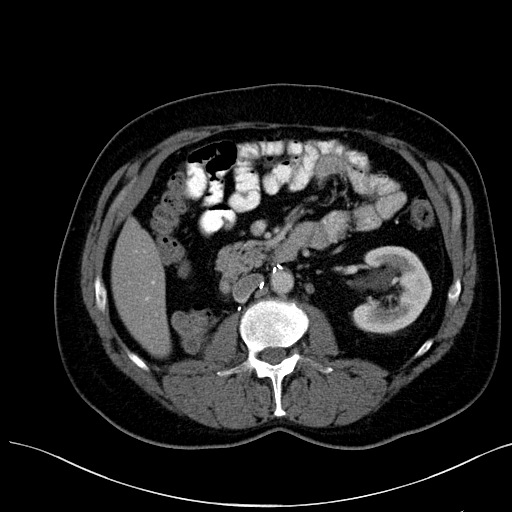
Picture 1: Contrast-enhanced CT, axial slice, soft-tissue window (W 400, L 90).
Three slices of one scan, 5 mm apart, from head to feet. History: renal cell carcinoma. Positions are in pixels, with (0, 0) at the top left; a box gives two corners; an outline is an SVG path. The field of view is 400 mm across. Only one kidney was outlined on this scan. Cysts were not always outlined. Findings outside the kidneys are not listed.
- Left kidney: 73 × 61 mm; outline M381 247H401L413 252L419 258L431 282L430 297L414 322L396 331L379 333L363 330L353 323L351 315L354 307L369 297L379 300L387 307L390 302L386 297L398 294V288L394 285L384 289L357 287L358 279L366 277L371 271L364 267L365 255Z
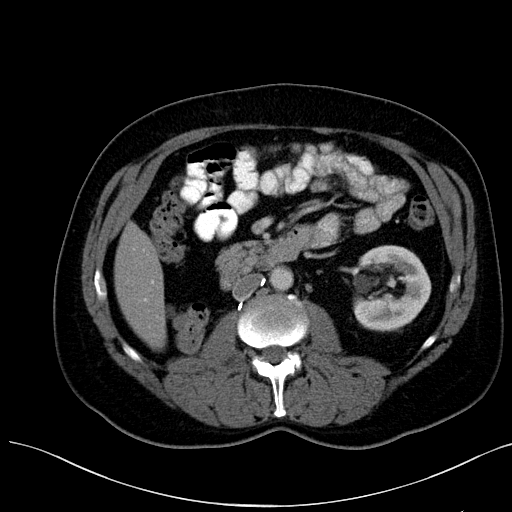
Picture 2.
- Left kidney: 70 mm in long axis; outline M380 246L402 247L419 258L430 280L429 297L409 323L392 330L365 327L358 323L353 310V298L357 291L355 277L361 275L378 278L376 285L360 294L364 298L375 293L377 297L388 293L397 297L402 295L405 286L398 280L394 286L386 285L388 276L399 274L391 267L376 271L360 269L359 260L365 252Z
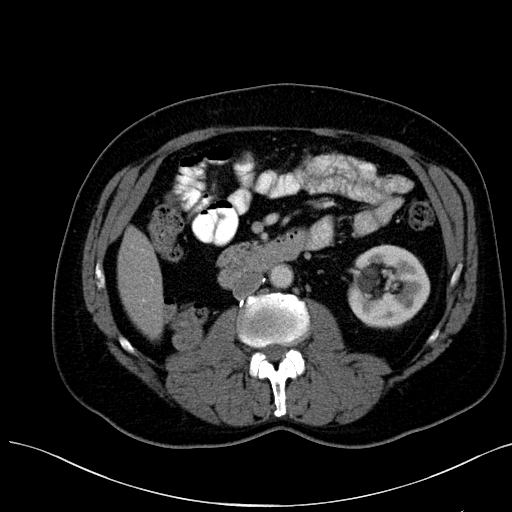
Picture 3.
- Left kidney: 67 × 64 mm; outline M382 245L396 246L413 253L429 282V293L420 310L405 322L387 327L363 323L352 311L348 298L356 257Z
- Mass in the left kidney: 10 × 8 mm, about 50 HU; box x1=401 y1=298 x2=413 y2=308